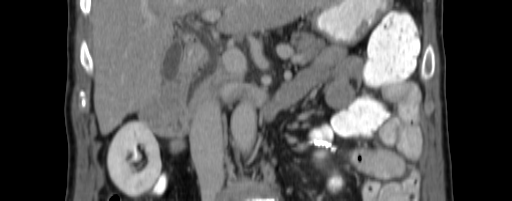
Coronal reformat of a contrast-enhanced CT, soft-tissue window (W 450, L 110).
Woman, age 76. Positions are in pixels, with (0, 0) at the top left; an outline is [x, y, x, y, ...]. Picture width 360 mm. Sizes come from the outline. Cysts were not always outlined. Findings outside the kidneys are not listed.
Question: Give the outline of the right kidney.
Answer: Outline [136, 120, 145, 124, 157, 137, 162, 169, 154, 185, 140, 196, 132, 198, 114, 185, 106, 161, 108, 145, 113, 135, 126, 122], 55 × 40 mm.